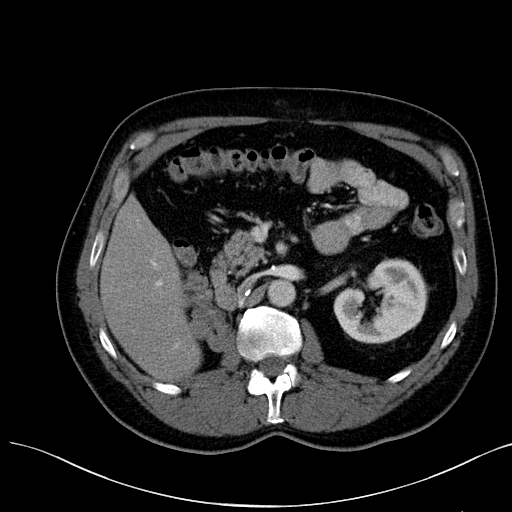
Axial slice of a contrast-enhanced CT, soft-tissue window (W 400, L 90).
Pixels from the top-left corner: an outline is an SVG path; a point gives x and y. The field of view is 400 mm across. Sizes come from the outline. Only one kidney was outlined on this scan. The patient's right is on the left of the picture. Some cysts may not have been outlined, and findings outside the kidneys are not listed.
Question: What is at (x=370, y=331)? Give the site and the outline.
Answer: Left kidney, 75 × 56 mm; outline M383 260L408 261L420 271L426 287V301L420 321L397 338L382 343L362 342L349 336L334 312L336 297L349 287L362 289L364 295L359 308L363 311L362 320L370 321L383 296L378 289H365L363 283Z.